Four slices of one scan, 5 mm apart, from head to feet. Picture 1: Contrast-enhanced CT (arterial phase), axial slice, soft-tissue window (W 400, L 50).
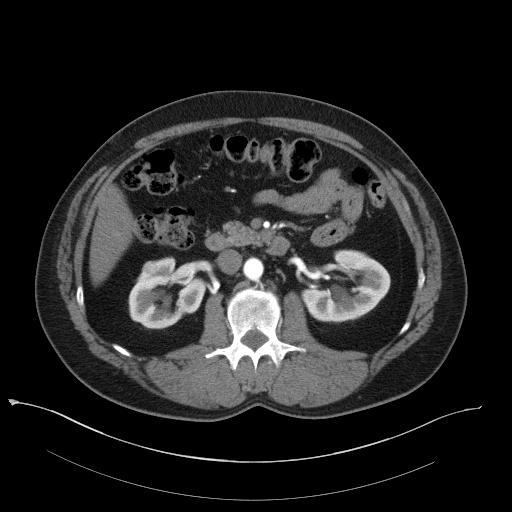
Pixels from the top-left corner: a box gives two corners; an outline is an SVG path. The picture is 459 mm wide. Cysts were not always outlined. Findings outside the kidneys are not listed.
FINDINGS:
1. Right kidney: 75 mm in long axis; outline M172 257L175 259L176 267L184 265L205 281L206 289L196 311L184 315L174 324L164 328H148L131 319L129 294L141 269L147 274L155 270V264L147 261Z.
2. Left kidney: 82 mm in long axis; outline M338 250L360 251L386 269L390 283L386 294L372 309L354 319H316L310 314L302 299V290L321 273L327 264L334 262V253Z.
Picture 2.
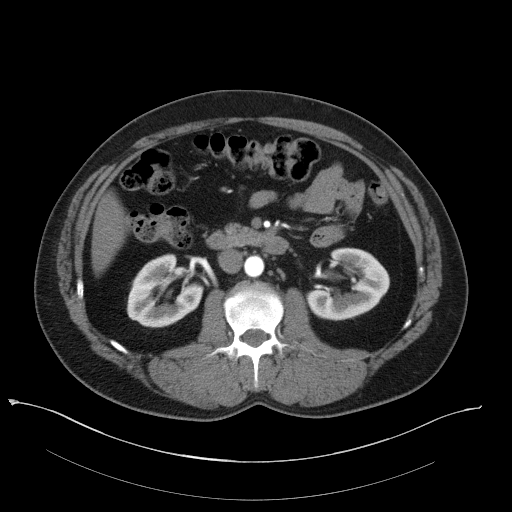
FINDINGS:
1. The picture shows the right kidney (part 1 of 2), 73 mm in long axis; outline M164 254H173L177 265L185 267L192 274L190 282L202 285V297L196 309L170 325H141L127 313L131 283L147 261Z.
2. The picture shows the right kidney (part 2 of 2), 10 mm in long axis; box x1=165 y1=290 x2=172 y2=298.
3. The picture shows the left kidney, 78 mm in long axis; outline M335 249H361L372 254L386 269L389 284L386 293L371 309L353 317L320 318L313 314L305 298L316 284L336 288L341 295L350 292V278L340 264L332 270L344 278H319L328 268L331 252Z.
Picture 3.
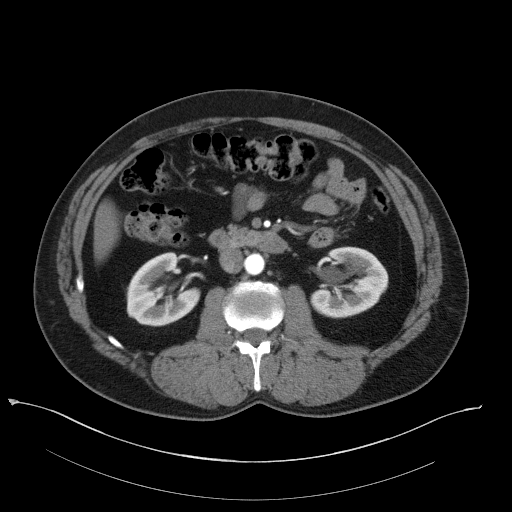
FINDINGS:
1. The picture shows the right kidney, 71 × 64 mm; outline M172 252L179 259L176 265L181 272L170 274L166 283L171 285L178 281L171 292L175 296L183 278L189 274L191 280L186 288L196 287L200 290L197 304L181 318L166 325L141 324L127 313V287L141 264L159 254Z.
2. The left kidney is seen (75 × 63 mm); outline M342 247L365 249L374 254L386 269L388 279L386 290L376 304L357 314L332 317L320 314L310 304V297L323 282L320 275L323 268L330 265L326 260L331 249Z.
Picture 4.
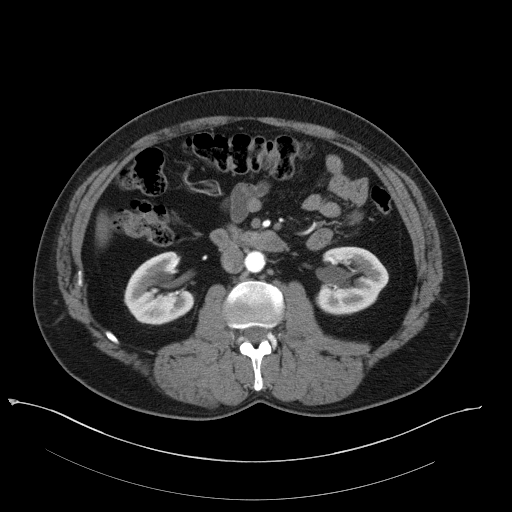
FINDINGS:
1. The picture shows the right kidney, 70 mm in long axis; outline M164 252H174L180 256L178 270L172 279H176L184 274H187L188 279L170 288L155 286L160 293L185 287L193 296V304L186 314L176 319L155 325L143 323L136 320L124 300L126 285L131 274L147 259Z.
2. The left kidney is seen (71 × 62 mm); outline M338 247L366 249L376 255L388 275L386 284L374 302L349 314H332L320 309L315 298L322 283L318 274L320 269L326 267L322 259L323 254Z.